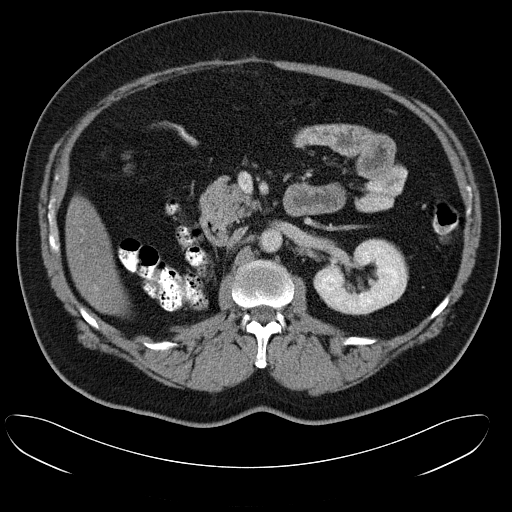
Contrast-enhanced CT (venous phase), axial slice, soft-tissue window (W 400, L 50).
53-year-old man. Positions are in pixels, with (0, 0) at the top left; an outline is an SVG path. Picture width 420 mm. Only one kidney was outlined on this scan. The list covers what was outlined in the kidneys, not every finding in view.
- Left kidney: 79 × 60 mm; outline M365 240H386L402 255L408 276L403 293L394 302L367 314H346L327 306L315 291L313 282L315 274L330 260L345 253L352 256L357 245Z